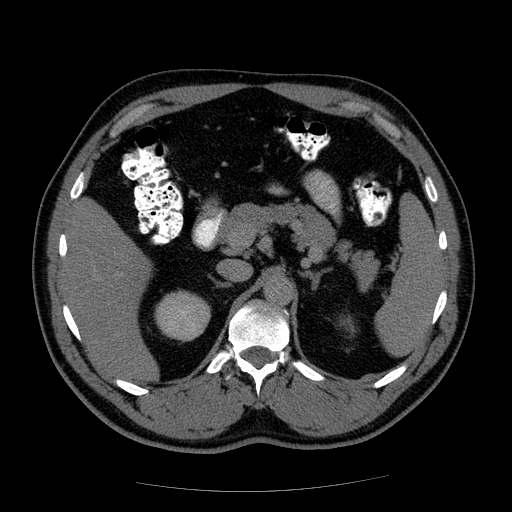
Picture 1: Axial slice of a contrast-enhanced CT (delayed phase), soft-tissue window (W 450, L 110).
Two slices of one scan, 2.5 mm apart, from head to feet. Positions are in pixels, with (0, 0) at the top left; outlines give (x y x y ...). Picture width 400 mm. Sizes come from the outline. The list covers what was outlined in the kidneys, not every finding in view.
- Right kidney: 4.5 × 4.2 cm, about 125 HU; outline (179 289 197 294 206 300 210 308 210 318 204 332 192 340 182 342 161 334 154 317 157 302 165 294)
- Left kidney: averaging 25 HU; outline (340 316 349 316 351 318 355 331 353 335 349 336 348 331 344 326 338 325)
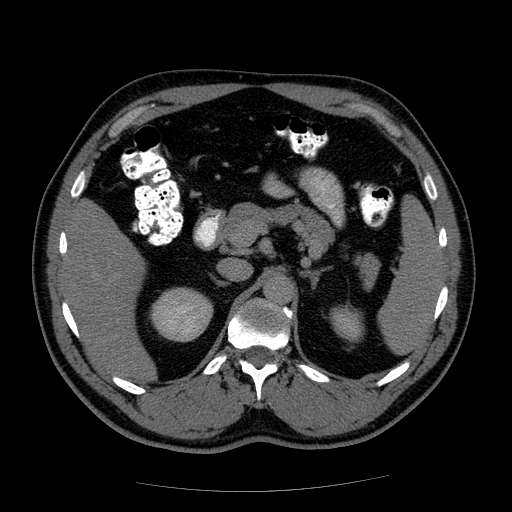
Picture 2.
- Right kidney: 5.2 × 4.5 cm, averaging 130 HU; outline (168 288 193 288 204 294 213 304 209 323 200 336 191 341 178 342 162 337 149 319 152 303)
- Left kidney: 3.6 × 2.7 cm, mean 80 HU; outline (348 302 363 312 365 332 362 341 350 343 336 335 328 320 330 307)